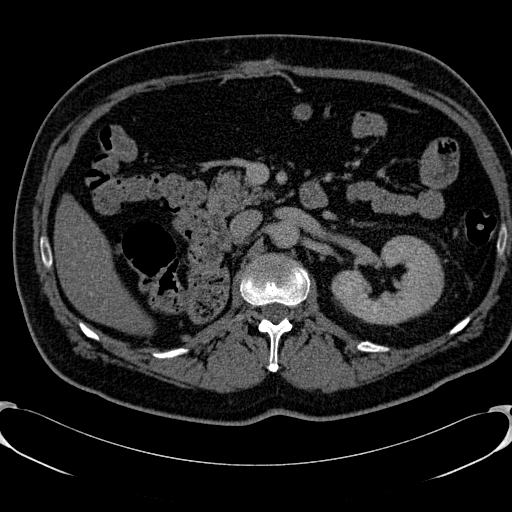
Picture 1: Venous-phase CT, axial slice, soft-tissue window (W 450, L 110).
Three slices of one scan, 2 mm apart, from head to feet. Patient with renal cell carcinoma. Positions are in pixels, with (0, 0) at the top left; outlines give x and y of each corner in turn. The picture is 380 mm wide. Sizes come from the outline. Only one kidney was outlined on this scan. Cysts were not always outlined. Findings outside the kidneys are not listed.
- Left kidney: 86 mm in long axis, averaging 110 HU; <outline>397 235 410 235 423 240 434 250 444 274 442 292 428 311 395 324 372 323 350 313 334 298 330 287 332 279 340 272 352 268 358 257 372 253 379 256 388 239</outline>
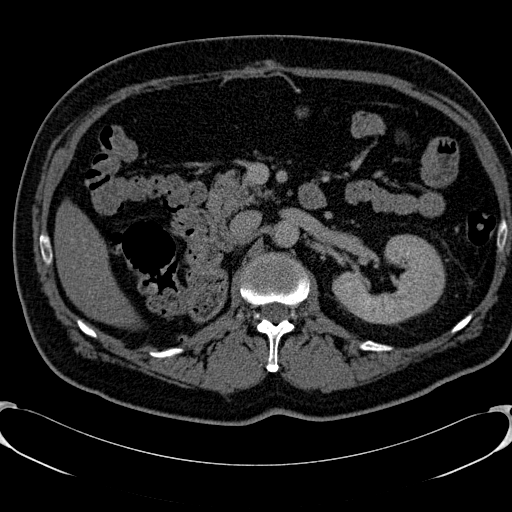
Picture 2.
- Left kidney: 86 × 62 mm, averaging 110 HU; <outline>398 234 412 234 424 239 436 250 445 272 443 292 428 310 394 324 375 323 354 315 336 299 332 291 333 279 352 270 360 259 374 253 380 259 377 267 374 267 371 261 359 266 360 271 370 283 371 292 376 294 394 291 396 288 390 275 397 277 404 270 387 265 384 261 384 250 388 239</outline>
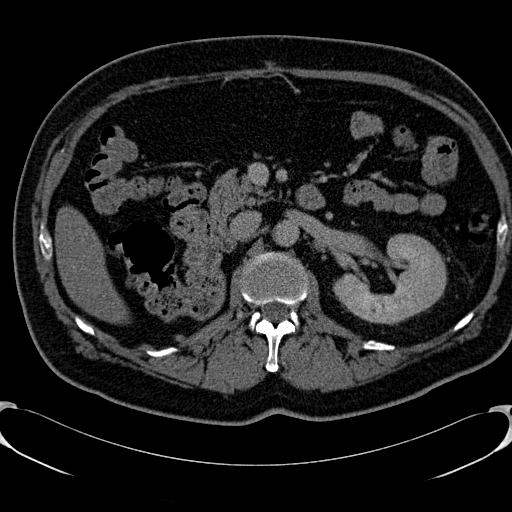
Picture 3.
- Left kidney: about 110 HU; <outline>410 233 422 237 440 254 446 271 443 294 427 309 393 324 372 322 348 310 335 296 332 288 334 281 347 272 353 272 353 267 357 264 369 282 371 292 392 293 395 286 385 266 379 262 374 267 362 261 374 254 385 255 388 240 395 234</outline>